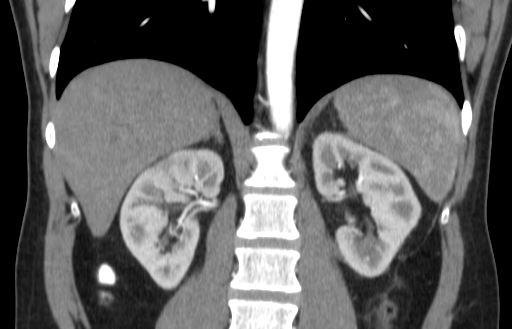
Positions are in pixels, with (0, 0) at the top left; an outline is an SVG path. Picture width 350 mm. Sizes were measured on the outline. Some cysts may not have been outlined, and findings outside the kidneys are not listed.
FINDINGS:
1. The right kidney is seen (101 × 57 mm); outline M184 148L210 149L222 159L223 179L219 191L205 211L199 212V239L187 271L176 286L164 289L156 284L124 242L120 228L122 203L138 174L163 156Z.
2. The left kidney is seen; outline M319 133H343L352 142L361 143L390 159L407 177L420 205L417 223L399 247L390 264L375 277H365L350 268L340 251L336 232L341 225L345 224L344 212H350L362 234L370 232L375 236L376 228L371 209L355 189L357 168L346 163L335 171L336 176L345 181L342 188L348 194L347 198L334 201L318 192L313 146Z.
Coronal reformat of an arterial-phase CT, soft-tissue window (W 400, L 40).